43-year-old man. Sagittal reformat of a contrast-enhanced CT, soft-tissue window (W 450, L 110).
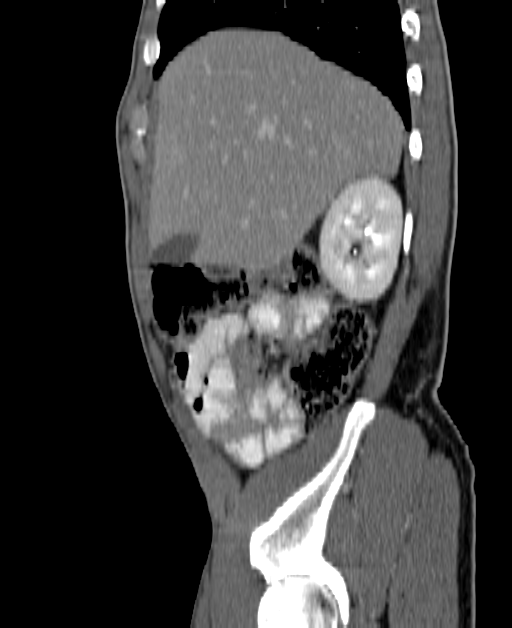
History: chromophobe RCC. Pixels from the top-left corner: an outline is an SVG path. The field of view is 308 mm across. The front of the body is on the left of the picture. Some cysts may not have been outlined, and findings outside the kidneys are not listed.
Right kidney: 8.0 cm in long axis; outline M364 174H378L394 185L402 201L403 222L398 262L392 282L382 297L371 303H353L329 287L319 267L320 225L343 185Z.